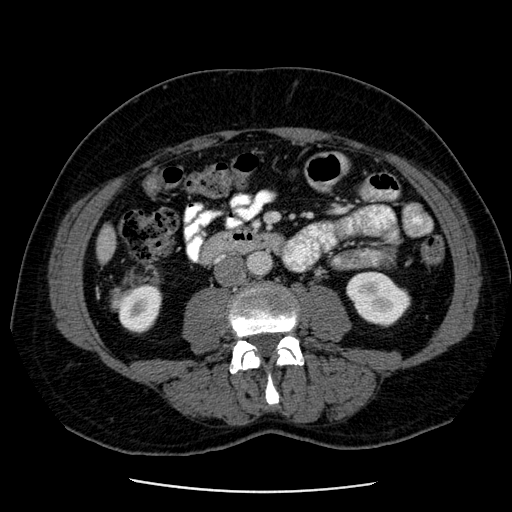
Picture 1: Axial slice of a contrast-enhanced CT, soft-tissue window.
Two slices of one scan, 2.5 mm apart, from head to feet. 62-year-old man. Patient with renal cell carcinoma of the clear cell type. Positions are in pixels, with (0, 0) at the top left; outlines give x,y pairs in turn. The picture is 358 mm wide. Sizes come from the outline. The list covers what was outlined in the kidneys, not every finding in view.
FINDINGS:
1. The picture shows the edge of the tumor in the right kidney, 1.8 × 1.2 cm; outline (115,288,120,288,130,292,123,305,115,309,110,307,110,294).
2. The right kidney is seen (3.8 cm in long axis); outline (147,283,157,286,162,299,156,321,144,333,131,333,121,326,117,314,112,309,119,308,126,301,131,293,125,290,127,288).
3. The picture shows the left kidney, 4.7 × 3.6 cm; outline (381,272,408,292,410,305,393,324,385,326,375,324,357,312,346,292,347,283,357,273).
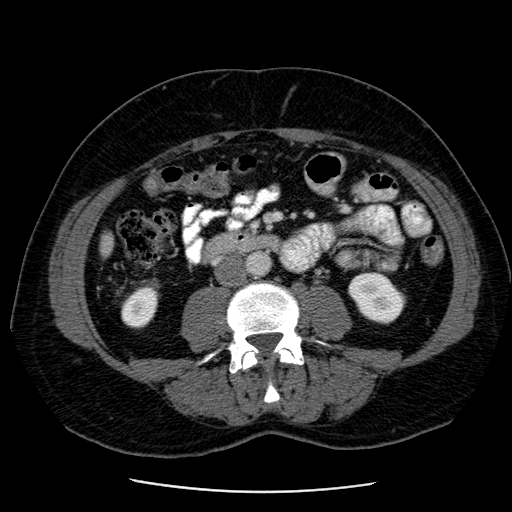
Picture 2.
FINDINGS:
1. The picture shows the right kidney, 3.3 × 2.6 cm; outline (146,285,150,286,157,290,159,295,157,311,153,319,146,327,141,329,128,327,121,322,120,318,120,302,124,296,136,287).
2. Left kidney: 4.2 × 3.1 cm; outline (364,272,376,272,392,282,405,296,405,304,397,319,388,323,369,320,360,314,349,293,349,284,354,276).